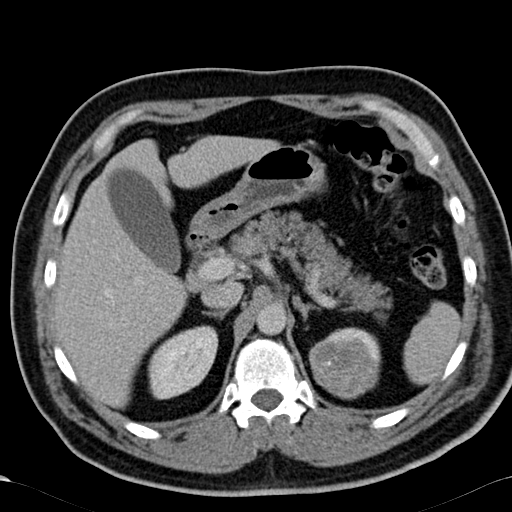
Picture 1: Contrast-enhanced CT, axial slice, soft-tissue window (W 350, L 50). 354 mm wide.
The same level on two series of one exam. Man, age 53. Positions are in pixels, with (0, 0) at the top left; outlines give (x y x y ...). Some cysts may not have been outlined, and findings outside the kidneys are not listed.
The picture shows the right kidney, 63 × 39 mm, about 125 HU; outline (206 325 214 328 217 336 216 353 212 366 202 382 179 395 162 399 155 398 150 387 149 365 157 346 166 339 195 326). Mass in the upper pole of the left kidney: 52 × 44 mm, mean 60 HU; outline (338 333 353 334 361 337 379 362 378 378 373 386 353 398 334 395 317 383 313 378 310 365 310 348 326 337). The picture shows the left kidney, mean 115 HU; outline (346 328 366 331 378 343 380 361 372 353 369 345 354 334 338 332 328 336 336 330).
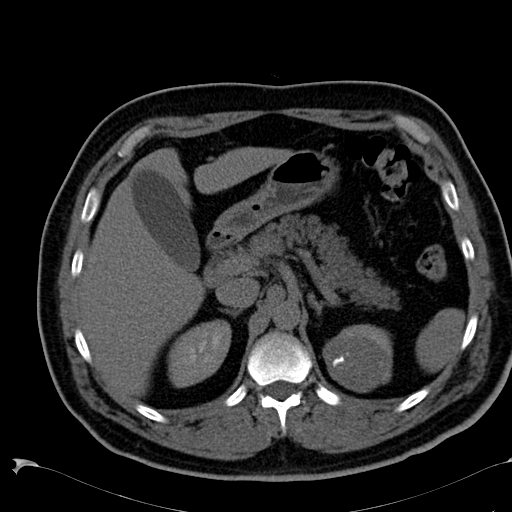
Picture 2: Contrast-enhanced CT (delayed phase), axial slice, soft-tissue window (W 450, L 110). 379 mm wide.
The picture shows the right kidney, 62 mm in long axis, mean 80 HU; outline (215 319 226 320 230 325 231 337 226 356 218 370 195 384 183 387 173 386 168 376 167 356 175 337 202 322). Mass in the upper pole of the left kidney: 54 mm in long axis, averaging 50 HU; outline (353 329 364 332 387 351 390 358 390 370 385 383 369 391 359 392 330 377 322 351 326 341 341 331). The left kidney is seen (about 70 HU); outline (356 324 370 324 380 327 390 333 392 343 391 375 389 381 386 382 390 376 391 358 381 344 375 338 364 332 353 328 340 331 342 328).
The mass in the upper pole of the left kidney measures 60 HU on picture 1 and 50 HU on picture 2 (delayed phase).
The mass in the upper pole of the left kidney proved to be chromophobe RCC.